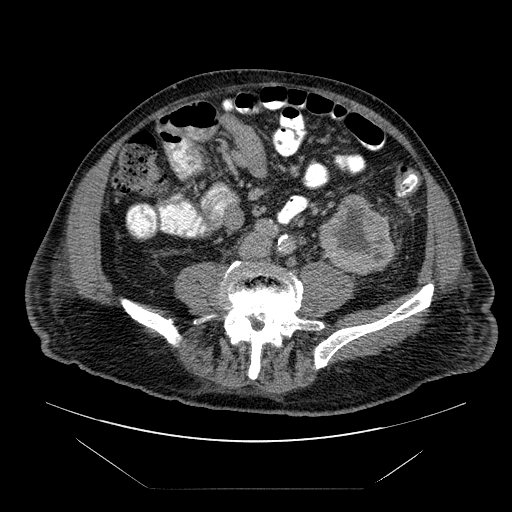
Axial slice of a contrast-enhanced CT, soft-tissue window (W 360, L 60).
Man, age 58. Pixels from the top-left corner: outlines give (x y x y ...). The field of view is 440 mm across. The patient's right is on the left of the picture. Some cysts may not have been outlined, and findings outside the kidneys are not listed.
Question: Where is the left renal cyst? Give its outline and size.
Answer: Outline (354 194 363 196 372 209 387 217 389 236 394 245 394 256 384 269 361 275 340 269 326 257 319 242 319 227 336 212 344 196), 72 × 62 mm.